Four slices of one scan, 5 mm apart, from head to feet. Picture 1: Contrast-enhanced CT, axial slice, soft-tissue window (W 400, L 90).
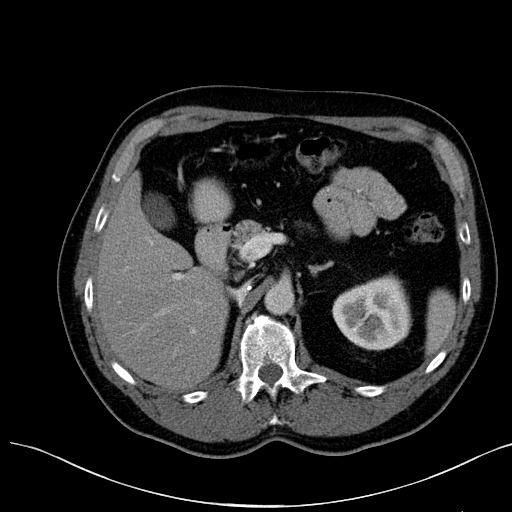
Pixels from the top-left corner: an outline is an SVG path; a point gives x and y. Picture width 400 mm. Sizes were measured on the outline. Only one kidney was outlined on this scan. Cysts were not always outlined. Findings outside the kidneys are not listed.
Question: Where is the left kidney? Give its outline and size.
Answer: Outline M382 276H395L401 282L409 306L411 323L406 336L392 347L382 349L357 346L344 336L332 313L334 301L355 286Z, 6.4 × 5.9 cm.
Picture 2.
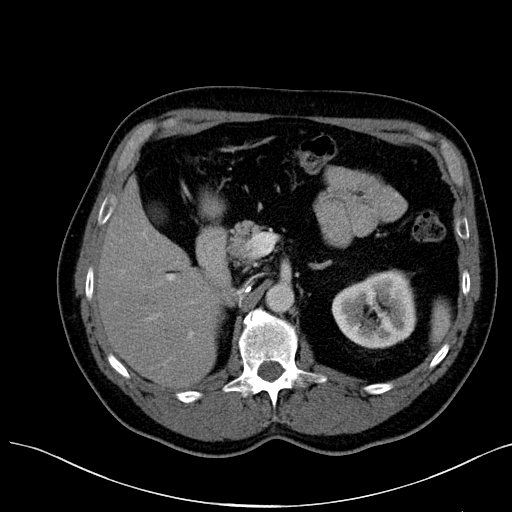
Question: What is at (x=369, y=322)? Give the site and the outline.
Answer: Left kidney, 6.8 cm in long axis; outline M391 270L402 272L409 280L415 305L416 320L410 334L387 347H365L349 340L332 314V301L336 294L373 274Z.
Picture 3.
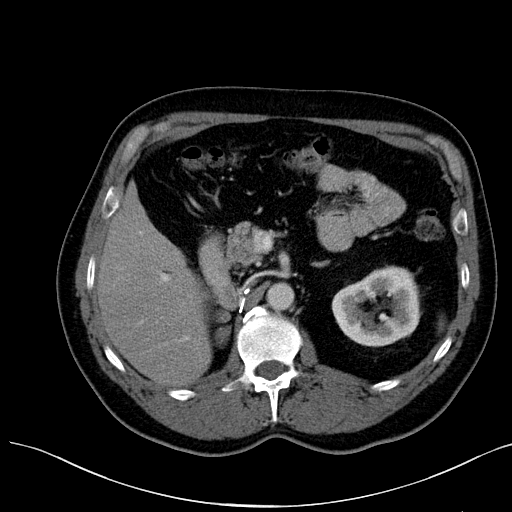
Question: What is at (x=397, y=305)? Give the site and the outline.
Answer: Left kidney, 7.1 cm in long axis; outline M388 266L406 269L413 275L419 290L420 316L413 332L382 346H366L350 339L334 317L331 305L334 296L374 270Z.
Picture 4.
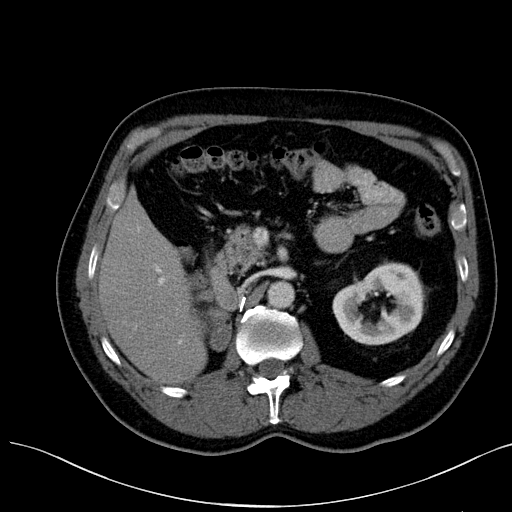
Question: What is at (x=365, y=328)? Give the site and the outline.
Answer: Left kidney, 7.3 cm in long axis; outline M380 265H407L417 274L422 286V312L419 324L396 340L378 345L363 344L349 337L333 313L332 303L336 294Z.